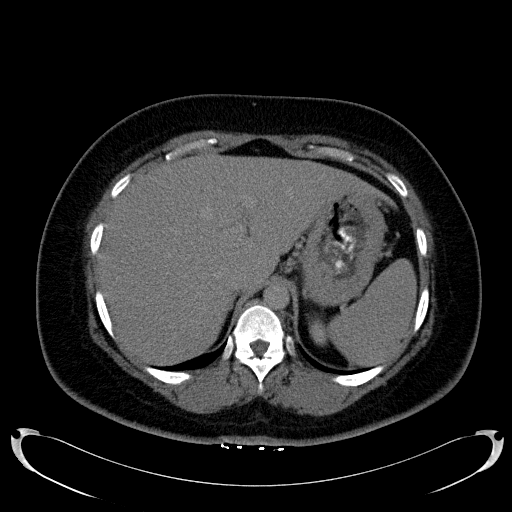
Picture 1: Axial slice of a contrast-enhanced CT, soft-tissue window.
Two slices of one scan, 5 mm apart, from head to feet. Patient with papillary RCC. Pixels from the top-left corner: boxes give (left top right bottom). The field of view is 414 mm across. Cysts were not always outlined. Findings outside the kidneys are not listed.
- Left kidney: 2.7 cm in long axis; box (309 315 327 345)
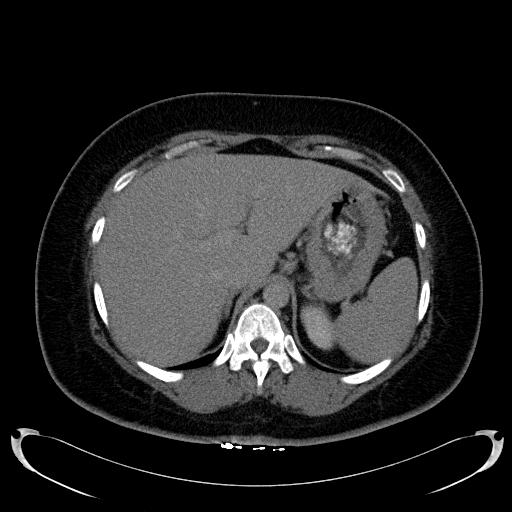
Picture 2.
- Left kidney: 4.3 × 2.4 cm; box (300 302 335 350)